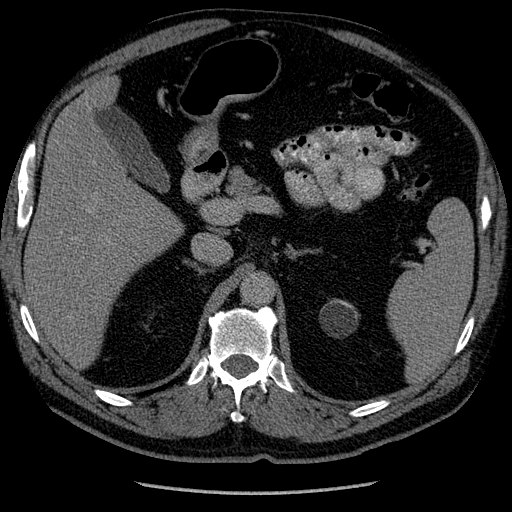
Picture 1: Contrast-enhanced CT (delayed phase), axial slice, soft-tissue window (W 450, L 110).
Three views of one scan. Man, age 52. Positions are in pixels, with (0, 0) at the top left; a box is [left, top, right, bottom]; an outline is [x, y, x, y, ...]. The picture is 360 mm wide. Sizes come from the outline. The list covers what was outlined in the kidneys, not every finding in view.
FINDINGS:
1. The picture shows a left renal cyst, 28 mm in long axis, about 0 HU; outline [335, 301, 354, 308, 357, 320, 355, 330, 340, 338, 327, 335, 319, 320, 322, 306].
2. The picture shows the left kidney, outline [337, 299, 350, 303, 356, 311, 357, 318, 353, 307, 336, 300, 328, 302].
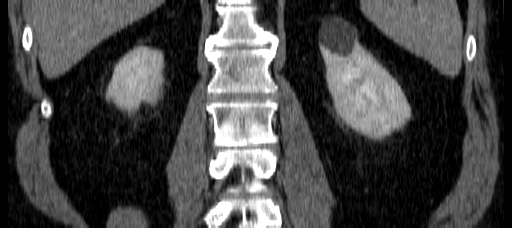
Picture 2: Coronal reformat of a contrast-enhanced CT (delayed phase), soft-tissue window (W 450, L 110).
FINDINGS:
1. Right kidney: 54 × 42 mm; outline [140, 43, 153, 46, 163, 52, 165, 83, 161, 98, 153, 106, 142, 104, 138, 113, 128, 116, 107, 102, 103, 94, 119, 57].
2. A left renal cyst is seen (31 × 27 mm, about 5 HU); outline [328, 18, 342, 18, 349, 22, 356, 29, 357, 38, 352, 52, 348, 56, 338, 56, 336, 54, 324, 48, 320, 44, 319, 32, 323, 22].
3. The left kidney is seen (84 × 50 mm, mean 165 HU); outline [358, 40, 401, 85, 411, 107, 411, 117, 400, 130, 381, 141, 375, 141, 337, 120, 325, 80, 325, 64, 319, 44, 338, 56, 347, 57].
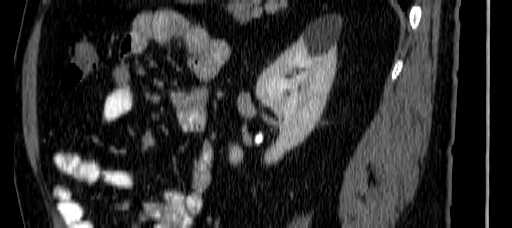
Picture 3: Contrast-enhanced CT (delayed phase), sagittal reformat, soft-tissue window (W 450, L 110).
FINDINGS:
1. Left kidney (part 1 of 4): 14 × 11 mm; outline [232, 146, 241, 147, 243, 154, 240, 162, 235, 165, 230, 162, 228, 156, 229, 147].
2. The picture shows the left kidney (part 2 of 4), 4 mm in long axis; box [246, 143, 251, 145].
3. The left kidney (part 3 of 4) is seen (10 mm in long axis); outline [258, 132, 261, 132, 263, 137, 262, 141, 257, 145, 255, 140].
4. The left kidney (part 4 of 4) is seen (averaging 160 HU); outline [300, 37, 309, 57, 322, 57, 336, 47, 337, 66, 319, 123, 301, 145, 290, 150, 277, 162, 268, 165, 262, 162, 264, 151, 276, 137, 270, 130, 270, 125, 262, 116, 264, 114, 271, 117, 273, 115, 268, 107, 260, 105, 255, 95, 258, 76].
5. A left renal cyst or adjoining cysts is seen (36 mm in long axis, about 0 HU); outline [327, 14, 339, 15, 341, 19, 341, 26, 336, 44, 322, 56, 308, 56, 302, 37, 302, 33, 310, 22].
Whole left renal cyst: 28 × 25 mm across and 30 mm from top to bottom; volume about 11 mL.